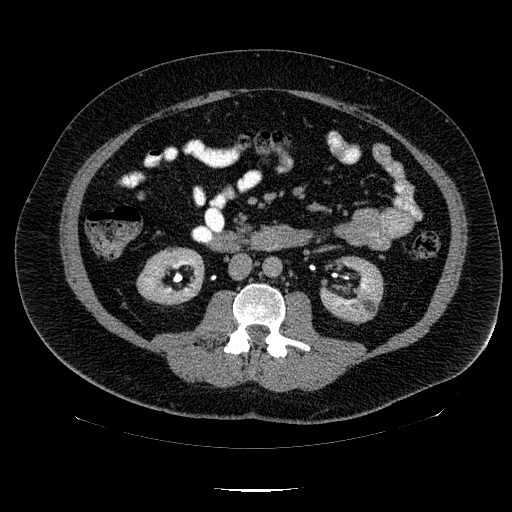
Picture 1: Contrast-enhanced CT, axial slice, soft-tissue window.
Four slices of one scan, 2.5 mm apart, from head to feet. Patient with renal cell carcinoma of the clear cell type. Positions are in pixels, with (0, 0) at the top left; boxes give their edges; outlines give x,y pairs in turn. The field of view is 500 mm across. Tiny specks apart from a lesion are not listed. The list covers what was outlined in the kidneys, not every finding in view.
FINDINGS:
1. Right kidney: 71 × 56 mm; outline (173,247,194,250,203,260,203,280,196,296,170,305,141,296,136,283,148,259,161,250,171,252).
2. The left kidney is seen (69 mm in long axis); outline (355,256,375,265,382,276,382,298,375,315,365,322,355,323,333,315,320,299,321,282,324,279,327,280,326,286,329,288,334,284,352,284,349,293,342,295,346,298,355,296,352,289,358,286,359,278,344,279,331,276,334,272,355,275,355,271,347,266,338,270,335,264,328,268,340,257).
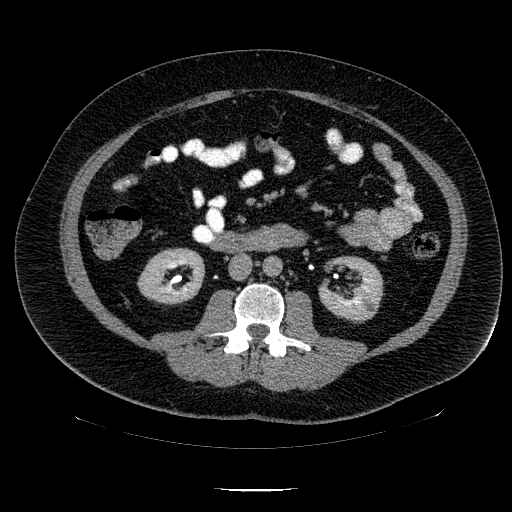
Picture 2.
FINDINGS:
1. The picture shows the right kidney, 70 × 55 mm; outline (187,248,202,258,203,280,196,295,190,299,166,304,147,299,138,288,138,278,148,260,163,250).
2. Left kidney (part 1 of 2): 8 mm in long axis; box (left=333, top=273, right=339, bottom=279).
3. The picture shows the left kidney (part 2 of 2), 70 × 64 mm; outline (361,257,379,270,383,283,382,296,371,318,353,322,335,316,320,302,318,288,324,278,329,279,329,289,336,290,336,285,341,292,344,288,349,289,348,284,360,282,346,278,350,270,347,266,340,271,335,265,327,273,324,266,333,258).
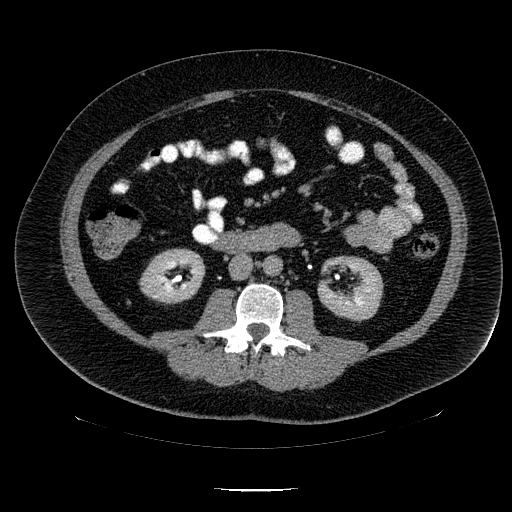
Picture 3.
FINDINGS:
1. Right kidney: 68 × 54 mm; outline (175,248,185,248,199,254,203,260,204,274,199,289,189,299,164,303,149,298,141,291,138,281,154,256).
2. Left kidney: 72 mm in long axis; outline (354,256,367,260,376,267,383,285,379,306,371,317,360,321,335,315,323,305,317,292,320,280,330,277,332,282,328,286,334,291,337,287,340,290,349,290,352,288,348,288,348,284,355,284,357,280,350,279,354,275,350,274,348,267,345,272,340,274,339,279,333,276,339,272,336,269,328,274,321,275,321,268,326,260,333,257).
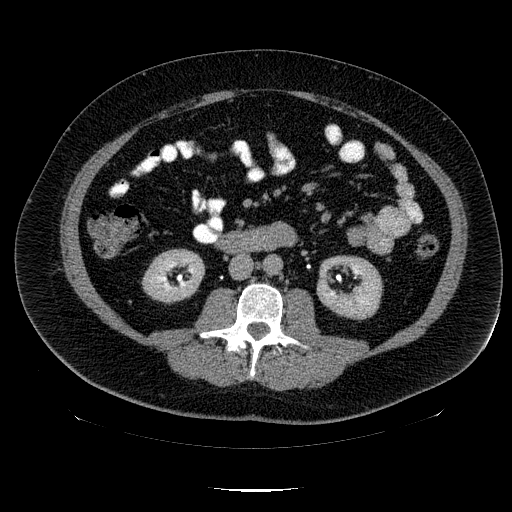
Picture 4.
FINDINGS:
1. The picture shows the right kidney, 65 mm in long axis; outline (172,249,190,250,200,256,204,266,203,277,196,291,187,298,170,303,152,299,144,292,141,282,154,257).
2. The picture shows the left kidney, 73 × 62 mm; outline (337,255,351,255,367,260,375,267,382,280,382,293,379,306,372,316,363,319,340,316,320,302,317,294,317,281,322,260).